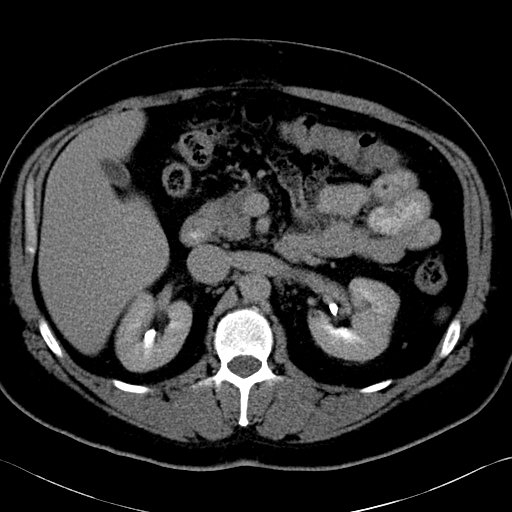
Picture 1: Delayed-phase CT, axial slice, soft-tissue window (W 300, L 70).
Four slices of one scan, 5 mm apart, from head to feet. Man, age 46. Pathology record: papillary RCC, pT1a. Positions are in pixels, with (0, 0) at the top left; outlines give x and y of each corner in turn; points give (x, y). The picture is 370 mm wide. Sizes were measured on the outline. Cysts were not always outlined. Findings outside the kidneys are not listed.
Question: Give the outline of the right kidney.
Answer: <outline>165 291 171 293 172 301 181 299 187 301 192 310 191 325 182 347 170 361 145 372 130 371 121 364 115 352 115 332 123 313 139 293 147 292 155 297</outline>, 6.5 cm in long axis, mean 90 HU.
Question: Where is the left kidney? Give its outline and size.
Answer: <outline>356 277 386 284 400 300 387 348 374 358 362 362 326 353 315 344 307 321 310 308 330 314 323 299 338 287 347 287</outline>, 7.0 × 5.7 cm.
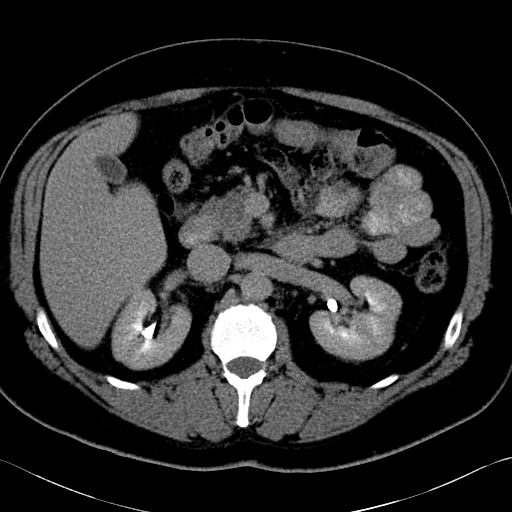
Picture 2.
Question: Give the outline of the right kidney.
Answer: <outline>148 287 159 301 158 293 164 288 169 292 171 303 186 301 191 314 189 331 180 348 167 361 149 368 131 368 116 360 112 354 113 324 120 308 137 288</outline>, 6.6 × 5.3 cm.
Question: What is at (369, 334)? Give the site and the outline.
Answer: Left kidney, 7.0 × 6.0 cm; <outline>364 275 377 278 393 286 402 300 401 311 395 322 393 338 389 347 373 358 357 361 342 359 327 352 315 340 310 330 310 314 314 311 326 308 326 300 331 298 340 287 343 286 349 290 350 282 355 276</outline>.
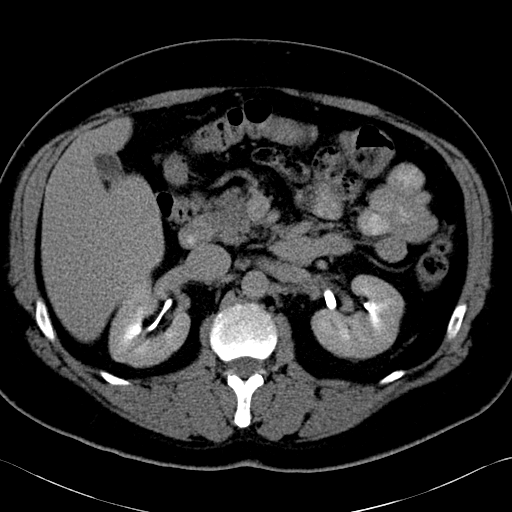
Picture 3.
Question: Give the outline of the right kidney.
Answer: <outline>150 277 154 282 160 280 172 300 171 309 177 304 175 297 185 299 188 306 190 326 183 344 167 359 157 364 136 367 112 359 108 345 109 332 122 300 129 295 136 283</outline>, 6.8 × 5.6 cm.
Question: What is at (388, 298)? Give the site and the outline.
Answer: Left kidney, 7.0 × 5.9 cm; <outline>356 275 375 276 390 284 401 295 404 307 398 332 388 349 371 357 353 359 339 357 319 344 310 321 314 311 325 307 325 300 334 295 339 307 341 302 337 293 344 291 353 300 356 309 363 310 358 297 351 289 351 282</outline>.
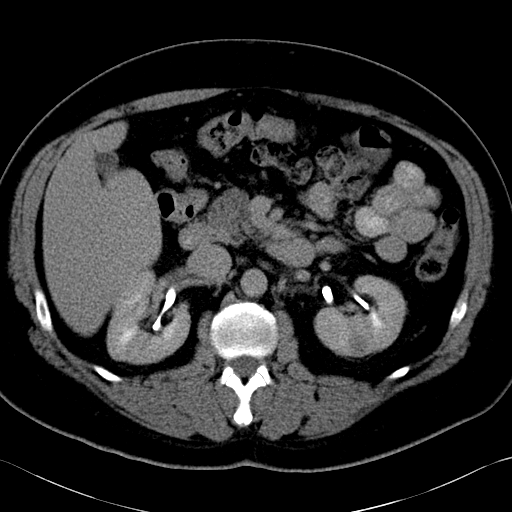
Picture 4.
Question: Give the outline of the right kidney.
Answer: <outline>152 269 157 277 162 277 167 289 175 294 174 304 182 301 188 304 188 334 180 348 157 362 136 364 115 360 110 356 106 342 113 306 117 298 130 290 139 272</outline>, 7.1 × 5.8 cm.
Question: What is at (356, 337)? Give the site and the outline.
Answer: Mass in the middle part of the left kidney, 1.8 × 1.5 cm, averaging 50 HU; <outline>353 332 363 334 367 340 367 347 365 352 359 356 351 354 348 347 348 337</outline>.
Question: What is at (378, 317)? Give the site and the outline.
Answer: Left kidney, 7.0 × 5.6 cm, mean 90 HU; <outline>373 275 399 287 406 302 406 313 398 335 386 348 357 357 365 353 368 339 363 333 353 331 347 337 347 346 354 356 342 356 324 346 315 333 313 320 315 314 324 306 325 299 332 295 334 303 338 306 349 300 353 300 349 287 357 277</outline>.